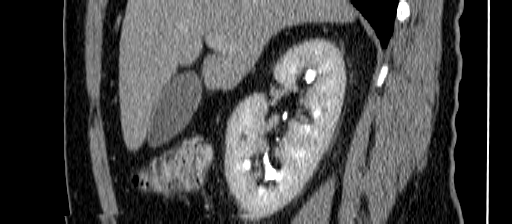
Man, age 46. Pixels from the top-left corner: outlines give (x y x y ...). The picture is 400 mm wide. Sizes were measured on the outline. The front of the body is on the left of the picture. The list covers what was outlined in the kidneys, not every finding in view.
[{"finding": "right kidney", "details": "15.1 × 7.9 cm", "outline": "(307 38 324 38 334 42 343 52 346 88 333 139 298 197 275 213 244 213 231 194 224 172 226 132 231 113 238 103 252 93 267 95 271 87 276 85 273 67 288 48)"}]
Contrast-enhanced CT (delayed phase), sagittal reformat, soft-tissue window.